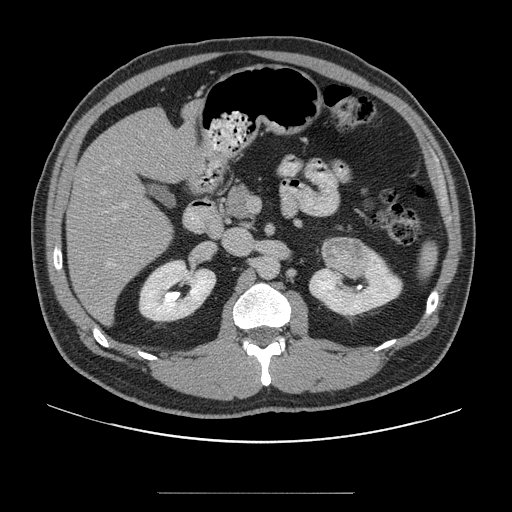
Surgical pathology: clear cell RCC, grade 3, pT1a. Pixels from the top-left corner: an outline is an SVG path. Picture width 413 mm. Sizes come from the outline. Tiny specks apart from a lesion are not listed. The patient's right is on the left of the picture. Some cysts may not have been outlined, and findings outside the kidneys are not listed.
FINDINGS:
1. The right kidney is seen (69 × 47 mm, mean 155 HU); outline M182 259L188 267L189 263H194L197 268L214 272L216 283L211 292L190 315L174 321L157 322L140 313L141 286L156 267L166 262Z.
2. Tumor in the left kidney: 43 × 32 mm, about 90 HU; outline M334 237H350L360 240L371 250L370 266L363 276L355 279L331 270L325 265L321 252L324 240Z.
3. The picture shows the left kidney, mean 140 HU; outline M370 248L386 260L391 271L403 283L397 297L377 308L352 316L332 311L313 297L309 288L314 272L325 266L347 277L342 280L345 285L361 283L362 280L359 278L371 266Z.
Axial slice of a contrast-enhanced CT, soft-tissue window (W 400, L 40).